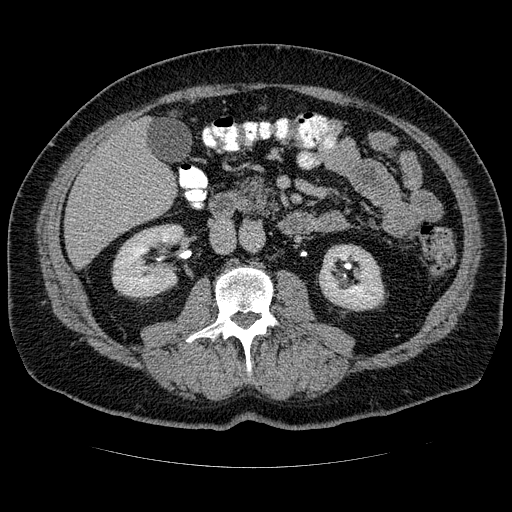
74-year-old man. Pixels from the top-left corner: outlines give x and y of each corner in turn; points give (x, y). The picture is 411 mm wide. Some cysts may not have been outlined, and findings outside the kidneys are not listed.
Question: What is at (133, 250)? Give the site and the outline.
Answer: Right kidney, 73 × 55 mm; <outline>170 223 180 225 183 229 186 247 183 260 174 263 179 269 176 272 177 285 145 298 119 294 113 286 111 270 121 244 136 233 156 225</outline>.
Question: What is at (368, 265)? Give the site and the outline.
Answer: Left kidney, 62 mm in long axis; <outline>350 244 370 253 380 270 385 293 382 305 355 311 335 305 324 297 318 277 327 249 335 245</outline>.
Delayed-phase CT, axial slice, soft-tissue window (W 350, L 50).